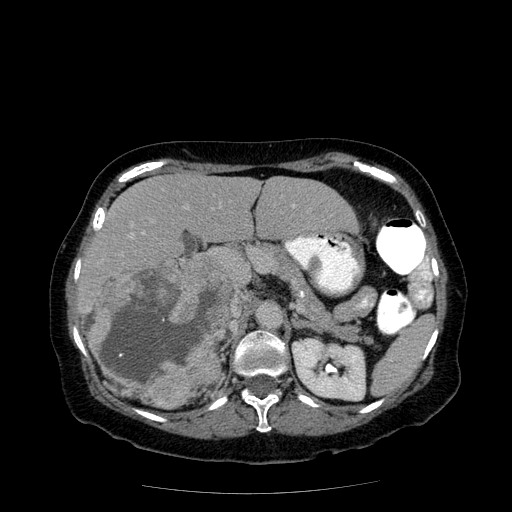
Picture 1: Axial slice of a delayed-phase CT, soft-tissue window (W 400, L 90).
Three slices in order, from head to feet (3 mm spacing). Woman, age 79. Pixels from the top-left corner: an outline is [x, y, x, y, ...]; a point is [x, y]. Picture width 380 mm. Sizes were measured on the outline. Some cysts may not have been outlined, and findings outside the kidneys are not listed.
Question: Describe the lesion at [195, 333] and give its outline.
Answer: Tumor in the right kidney, 120 × 107 mm, about 80 HU; outline [196, 254, 205, 254, 223, 267, 236, 285, 241, 311, 236, 319, 235, 329, 231, 333, 228, 332, 227, 338, 217, 347, 221, 366, 218, 380, 200, 388, 195, 396, 180, 407, 169, 409, 158, 407, 147, 399, 140, 397, 134, 389, 105, 373, 88, 346, 85, 331, 86, 318, 92, 313, 105, 284, 115, 277, 127, 273, 136, 274, 167, 260, 176, 261, 180, 265].
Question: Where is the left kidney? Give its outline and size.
Answer: Outline [310, 338, 324, 344, 359, 347, 365, 363, 364, 396, 358, 400, 324, 397, 311, 392, 296, 373, 292, 344], 66 mm in long axis.
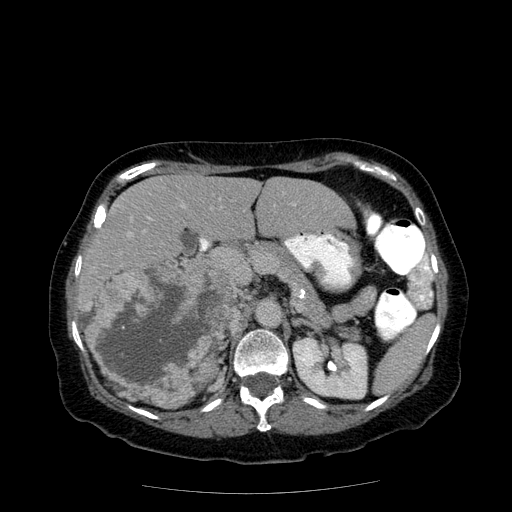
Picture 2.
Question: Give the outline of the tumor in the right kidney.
Answer: Outline [196, 256, 204, 256, 221, 268, 235, 286, 234, 302, 238, 310, 237, 318, 232, 329, 226, 331, 224, 338, 213, 350, 218, 366, 216, 377, 183, 405, 176, 408, 164, 408, 141, 398, 133, 391, 111, 380, 103, 372, 85, 341, 86, 318, 92, 312, 100, 290, 115, 275, 130, 269, 146, 269, 171, 259, 177, 260, 182, 267], 119 × 109 mm, about 80 HU.
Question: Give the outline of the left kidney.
Answer: Outline [310, 338, 320, 344, 352, 343, 363, 347, 367, 357, 367, 389, 364, 396, 351, 399, 324, 396, 313, 392, 300, 380, 297, 373, 292, 351, 293, 344, 298, 340], 66 × 47 mm, mean 180 HU.
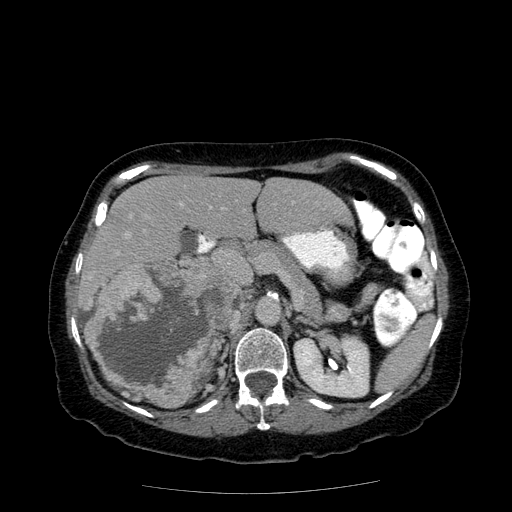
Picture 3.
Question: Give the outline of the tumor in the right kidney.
Answer: Outline [194, 258, 205, 258, 233, 282, 236, 295, 233, 302, 235, 315, 229, 327, 219, 333, 212, 343, 210, 355, 213, 358, 213, 370, 200, 391, 182, 405, 168, 408, 156, 405, 128, 388, 106, 380, 86, 345, 83, 333, 84, 323, 94, 310, 97, 295, 114, 274, 130, 265, 147, 267, 173, 259, 179, 266, 183, 268], 119 mm in long axis, mean 80 HU.
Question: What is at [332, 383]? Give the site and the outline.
Answer: Left kidney, 66 × 49 mm; outline [352, 338, 366, 344, 369, 354, 369, 388, 367, 393, 358, 397, 342, 397, 319, 393, 314, 390, 299, 375, 293, 352, 294, 344, 299, 340, 308, 339, 320, 348, 331, 342].
Pathology of the tumor in the right kidney: clear cell RCC.